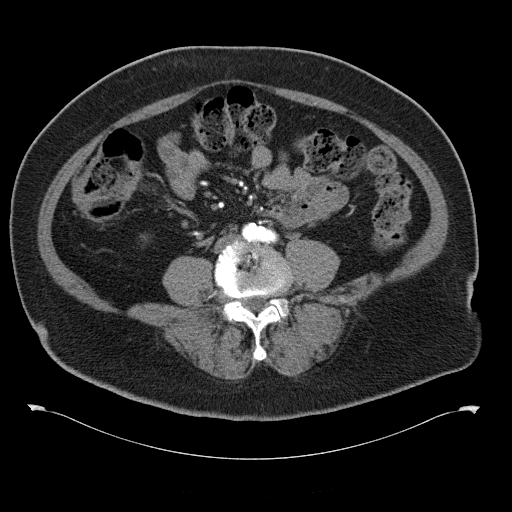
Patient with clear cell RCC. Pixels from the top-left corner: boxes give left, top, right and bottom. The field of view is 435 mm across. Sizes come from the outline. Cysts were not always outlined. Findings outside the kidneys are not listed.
The picture shows the right kidney, 6 mm in long axis; <box>140 235 146 239</box>.
Axial slice of a contrast-enhanced CT, soft-tissue window (W 400, L 40).